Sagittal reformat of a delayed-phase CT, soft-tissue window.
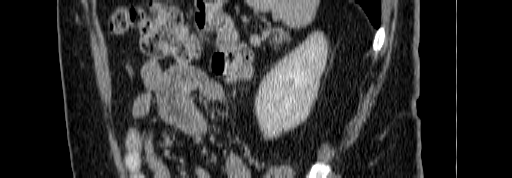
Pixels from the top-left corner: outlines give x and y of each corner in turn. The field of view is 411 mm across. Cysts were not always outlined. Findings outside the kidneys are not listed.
The left kidney is seen (99 × 46 mm); <outline>311 32 323 32 328 45 328 55 319 90 309 114 302 124 270 140 264 139 254 110 255 97 264 75</outline>.